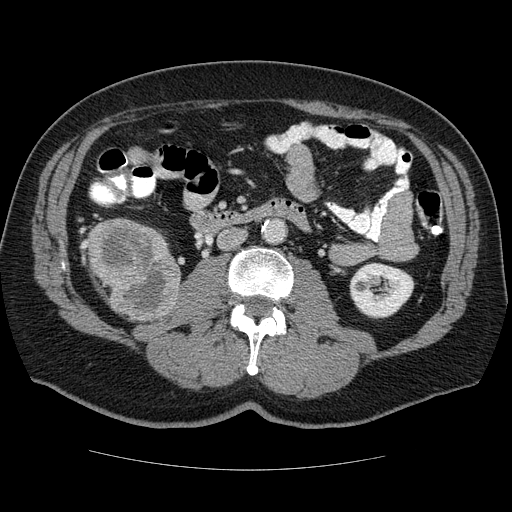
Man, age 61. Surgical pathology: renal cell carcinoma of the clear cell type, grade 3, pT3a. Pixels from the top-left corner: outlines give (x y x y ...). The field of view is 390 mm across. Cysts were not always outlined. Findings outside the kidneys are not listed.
[{"finding": "right renal mass", "details": "88 × 61 mm", "outline": "(125 218 154 228 163 236 180 273 177 298 168 314 153 320 133 321 111 308 108 302 110 289 90 273 87 238 91 228 110 219)"}, {"finding": "left kidney", "details": "49 × 42 mm", "outline": "(380 263 402 270 412 278 414 285 411 294 395 313 376 318 362 313 356 307 350 285 352 276 361 266)"}]
Venous-phase CT, axial slice, soft-tissue window (W 400, L 50).